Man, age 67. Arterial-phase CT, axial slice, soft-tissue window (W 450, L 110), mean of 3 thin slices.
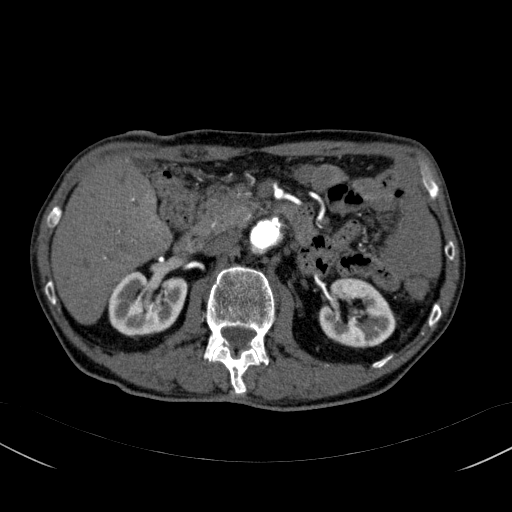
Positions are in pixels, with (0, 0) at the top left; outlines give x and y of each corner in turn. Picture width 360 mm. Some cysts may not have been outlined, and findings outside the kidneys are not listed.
FINDINGS:
1. Right kidney: 61 mm in long axis; <outline>139 272 148 278 152 275 160 275 165 279 175 276 185 280 187 285 186 297 172 325 164 330 142 335 127 335 115 329 109 318 109 301 114 288 125 275</outline>.
2. The picture shows the left kidney, 56 × 47 mm; <outline>335 280 363 280 382 294 395 320 394 330 378 345 353 347 325 335 319 321 319 312 325 303 324 293</outline>.